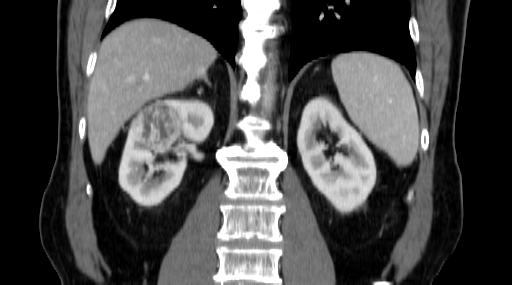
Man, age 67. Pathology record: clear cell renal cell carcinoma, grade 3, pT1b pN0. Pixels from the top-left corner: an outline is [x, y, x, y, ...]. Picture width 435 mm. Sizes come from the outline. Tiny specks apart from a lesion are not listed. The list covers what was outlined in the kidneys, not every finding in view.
Right renal mass: 4.8 × 4.1 cm, mean 120 HU; outline [159, 100, 178, 109, 184, 121, 184, 131, 165, 149, 153, 149, 134, 140, 129, 134, 129, 126, 132, 118, 143, 106]. Right kidney: outline [170, 97, 176, 100, 201, 100, 211, 109, 213, 124, 207, 137, 189, 153, 181, 182, 159, 204, 149, 208, 137, 204, 120, 186, 118, 180, 118, 167, 128, 133, 134, 140, 153, 149, 165, 150, 183, 134, 185, 122, 175, 106, 163, 101]. Left kidney: 10.4 × 5.8 cm; outline [314, 97, 325, 97, 333, 103, 372, 153, 376, 171, 373, 187, 363, 204, 350, 213, 340, 213, 315, 187, 298, 151, 297, 136, 301, 115, 306, 103].
Contrast-enhanced CT, coronal reformat, soft-tissue window (W 400, L 90).